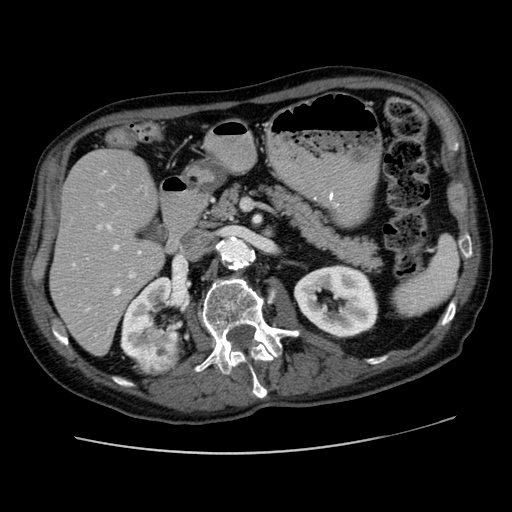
Picture 1: Axial slice of a contrast-enhanced CT, soft-tissue window (W 450, L 110).
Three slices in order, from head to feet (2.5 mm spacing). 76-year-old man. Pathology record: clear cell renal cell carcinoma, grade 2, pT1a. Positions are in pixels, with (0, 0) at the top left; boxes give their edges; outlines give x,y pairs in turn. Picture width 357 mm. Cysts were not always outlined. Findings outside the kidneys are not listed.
- Right kidney: outline (161,276,168,277,175,308,162,309,157,314,155,321,159,323,162,314,175,316,179,340,165,331,148,332,133,359,125,354,120,346,120,333,129,304,147,284)
- Right renal mass: 36 × 30 mm; outline (148,333,168,333,181,344,183,353,178,363,164,373,148,374,138,371,135,357)
- Left kidney: 61 × 48 mm; outline (333,266,349,267,364,273,377,303,377,315,373,324,355,335,343,337,318,328,303,315,294,294,295,286,303,276,317,269)
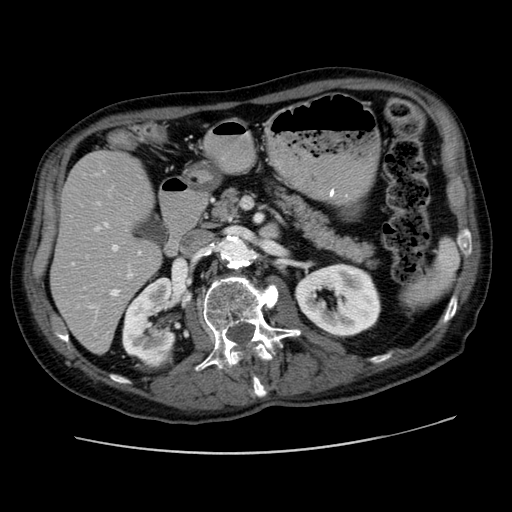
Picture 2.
- Right kidney: 61 mm in long axis; outline (160,277,167,277,176,303,174,307,157,316,174,314,174,325,171,327,175,337,172,349,164,339,158,337,143,347,141,360,128,355,124,349,122,333,125,314,133,299,147,284)
- Edge of the right renal mass: 24 mm in long axis; outline (159,337,164,339,171,346,172,360,171,364,166,367,149,370,142,361,143,347,148,346)
- Left kidney: 61 × 50 mm; outline (339,263,364,270,370,275,378,293,380,309,377,319,372,326,353,335,335,335,320,328,301,310,296,297,296,288,305,276)
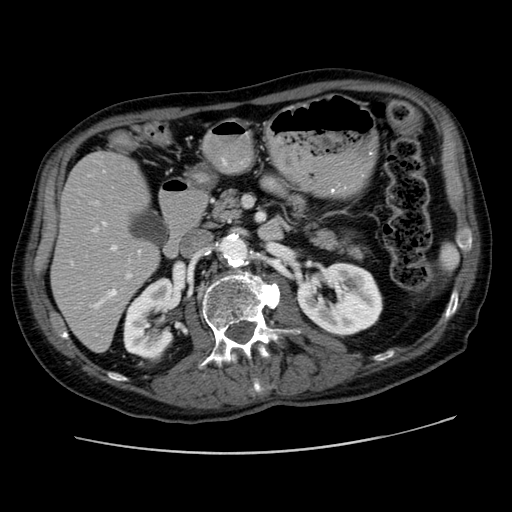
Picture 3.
- Right kidney: 59 mm in long axis; outline (166,277,172,285,176,303,174,322,170,326,172,341,162,356,153,354,151,359,129,353,123,340,129,305,149,284)
- Edge of the right renal mass: 7 mm in long axis; box (left=151, top=355, right=160, bottom=360)
- Left kidney: 61 mm in long axis; outline (339,262,350,263,370,272,382,303,374,324,348,335,338,335,317,325,303,312,297,295,302,283,310,279,315,273)